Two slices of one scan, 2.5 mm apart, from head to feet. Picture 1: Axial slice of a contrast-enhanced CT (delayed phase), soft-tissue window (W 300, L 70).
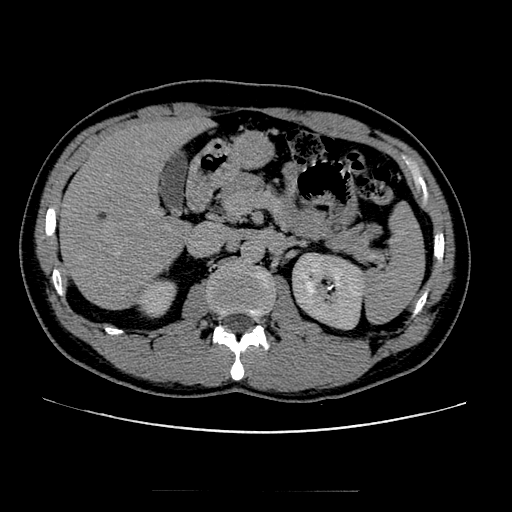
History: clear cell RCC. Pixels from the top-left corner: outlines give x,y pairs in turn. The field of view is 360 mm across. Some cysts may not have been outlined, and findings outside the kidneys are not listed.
- Right kidney: 33 mm in long axis, about 95 HU; outline (159,278,173,280,177,286,174,300,169,309,163,316,156,318,150,318,142,315,136,307,136,302,143,287)
- Left kidney: 63 × 50 mm, averaging 105 HU; outline (318,253,338,256,363,271,365,287,361,310,352,329,342,330,307,315,296,302,291,278,295,262,302,254)
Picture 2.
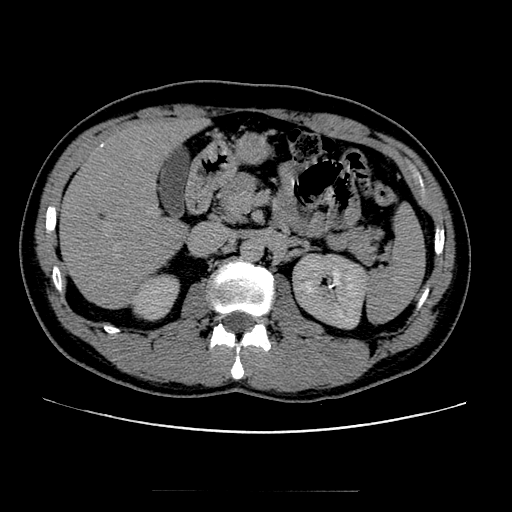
- Right kidney: 40 × 28 mm, averaging 100 HU; outline (162,273,175,275,179,282,179,290,170,311,156,320,135,317,131,308,131,300,144,280)
- Left kidney: 62 mm in long axis, about 100 HU; outline (309,253,336,254,359,264,365,270,366,289,361,315,352,329,341,329,325,323,308,314,296,301,292,286,292,271,296,262)